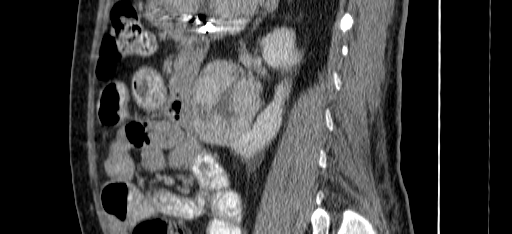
TECHNIQUE: Sagittal reformat of a contrast-enhanced CT, soft-tissue window (W 360, L 60).
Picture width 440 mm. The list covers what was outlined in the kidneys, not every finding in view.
FINDINGS:
1. Right renal mass: 77 × 60 mm, averaging 80 HU.
2. The right kidney (part 1 of 2) is seen.
3. The picture shows the right kidney (part 2 of 2), 42 × 37 mm.